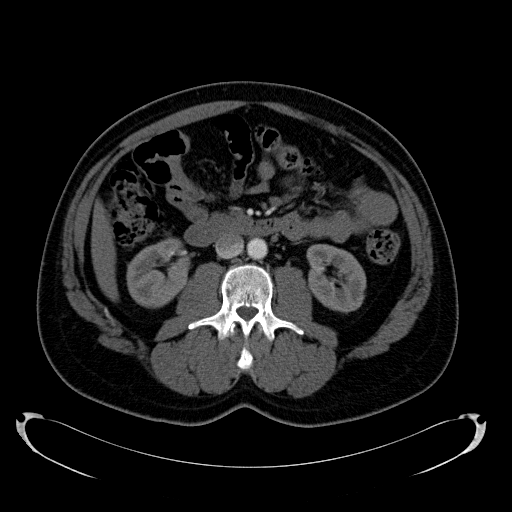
Contrast-enhanced CT (arterial phase), axial slice, soft-tissue window (W 450, L 110).
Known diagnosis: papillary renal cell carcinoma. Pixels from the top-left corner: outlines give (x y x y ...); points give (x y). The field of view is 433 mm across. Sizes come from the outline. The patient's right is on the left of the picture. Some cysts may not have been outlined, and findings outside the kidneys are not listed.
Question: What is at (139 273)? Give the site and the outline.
Answer: Right kidney, 6.5 cm in long axis, averaging 65 HU; outline (170 237 181 240 190 259 184 287 159 307 150 308 138 304 131 296 127 285 128 264 147 246).
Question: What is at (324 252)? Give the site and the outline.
Answer: Left kidney, 6.7 × 4.7 cm, mean 65 HU; outline (326 244 353 255 363 269 365 277 364 298 360 307 347 312 330 309 312 294 308 285 310 265 306 255 310 246).